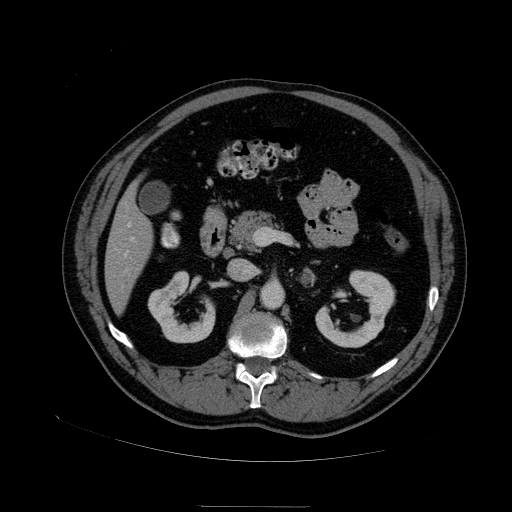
Picture 1: Axial slice of a contrast-enhanced CT, soft-tissue window (W 450, L 110).
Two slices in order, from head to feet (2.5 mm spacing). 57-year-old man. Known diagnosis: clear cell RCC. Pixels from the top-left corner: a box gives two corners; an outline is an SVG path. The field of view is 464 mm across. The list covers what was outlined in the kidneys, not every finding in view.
FINDINGS:
1. The picture shows the right kidney, outline M180 271L187 272L189 282L194 281L195 287L185 296L178 297L179 301L173 307L177 319L187 324L198 319L200 312L205 310L204 305L200 301V296L204 295L213 302L215 310L211 333L207 337L193 343H176L166 339L147 306L152 291L165 285L175 272Z.
2. Left kidney (part 1 of 3): 1.8 × 1.4 cm; outline M338 288H341L350 291L351 294L347 296V301L340 302L338 299L332 297L334 291Z.
3. The left kidney (part 2 of 3) is seen; outline M363 270L381 274L393 286L395 300L376 338L360 347H341L324 338L315 322L316 313L323 305L335 304L336 309H329L331 318L339 319L340 328L345 332L356 328L370 317L367 302L348 281L350 272Z.
4. The left kidney (part 3 of 3) is seen (0.8 × 0.6 cm); box x1=352 y1=315 x2=360 y2=321.
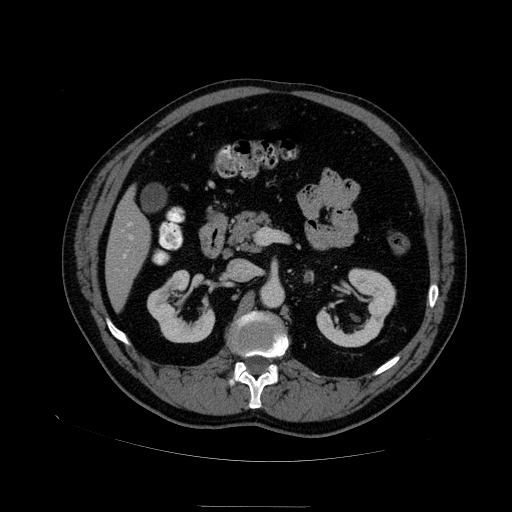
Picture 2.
FINDINGS:
1. Right kidney: outline M180 270L189 272L190 282L194 281L195 286L185 300L179 315L188 322L197 319L200 315L198 309L202 305L204 298L208 301L214 315L211 332L198 342L176 343L166 339L147 309V298L152 291L163 285L173 272Z.
2. Left kidney (part 1 of 2): outline M353 268L379 272L394 286L396 299L376 338L357 347L339 346L326 338L317 326L316 316L329 302L343 300L327 310L332 318L334 315L338 316L340 327L345 333L352 332L369 315L367 303L358 300L352 293L338 295L343 281L349 283L348 272Z.
3. Left kidney (part 2 of 2): 0.8 cm in long axis; box x1=353 y1=315 x2=359 y2=321.